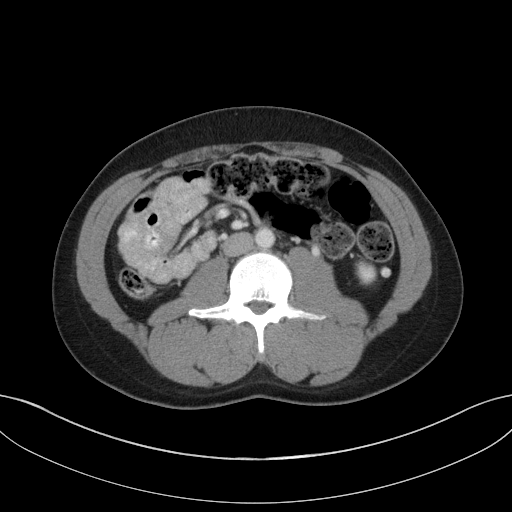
Axial slice of a venous-phase CT, soft-tissue window (W 400, L 50).
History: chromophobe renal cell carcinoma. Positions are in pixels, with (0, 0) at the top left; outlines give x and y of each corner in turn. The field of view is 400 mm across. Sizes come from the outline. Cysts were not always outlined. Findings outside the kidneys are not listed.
- Left kidney: 21 × 16 mm, averaging 95 HU; <outline>365 260 373 265 376 270 376 276 372 283 366 285 360 283 355 273 356 261</outline>